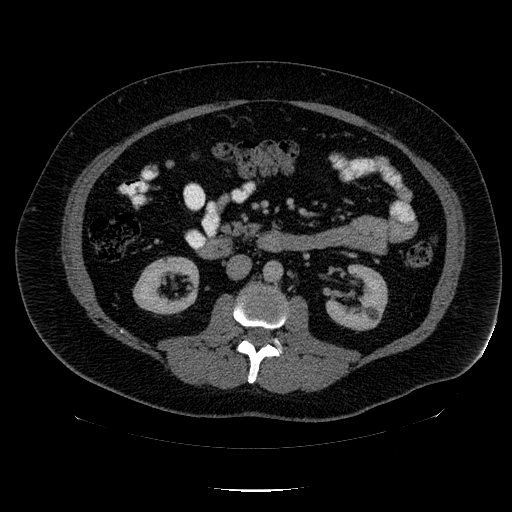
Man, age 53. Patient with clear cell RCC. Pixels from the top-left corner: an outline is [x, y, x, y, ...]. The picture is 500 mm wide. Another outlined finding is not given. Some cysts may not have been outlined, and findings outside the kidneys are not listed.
| Finding | Details | Position |
|---|---|---|
| Right kidney | 70 × 56 mm, about 130 HU | outline [168, 257, 187, 258, 198, 271, 196, 298, 193, 304, 180, 312, 169, 314, 155, 313, 138, 306, 132, 291, 145, 267, 161, 258, 165, 262] |
| Left kidney | mean 125 HU | outline [351, 264, 361, 264, 375, 270, 385, 281, 387, 302, 381, 320, 371, 329, 358, 331, 342, 326, 327, 313, 325, 304, 330, 290, 343, 293, 353, 290, 354, 298, 338, 296, 336, 300, 349, 307, 360, 304, 357, 297, 362, 294, 363, 284, 359, 279, 356, 280, 356, 284, 350, 283, 355, 279, 347, 271] |
| Left renal cyst | 17 × 12 mm, averaging 30 HU | outline [375, 307, 379, 313, 378, 319, 374, 320, 368, 318, 365, 312, 365, 308] |
Axial slice of a contrast-enhanced CT, soft-tissue window (W 450, L 110).